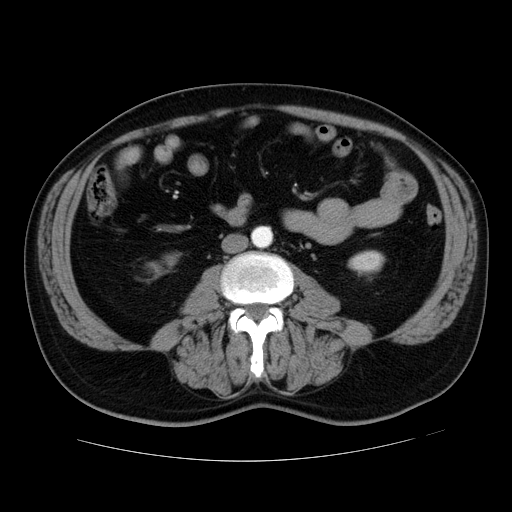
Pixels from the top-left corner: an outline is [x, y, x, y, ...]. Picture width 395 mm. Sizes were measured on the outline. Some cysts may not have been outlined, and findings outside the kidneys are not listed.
The right kidney is seen; outline [171, 253, 179, 253, 178, 259, 174, 265, 168, 266, 163, 264, 163, 271, 158, 275, 155, 275, 153, 273, 149, 271, 146, 266, 146, 263, 148, 262, 160, 262, 162, 257, 167, 254]. Left kidney: 30 mm in long axis; outline [366, 250, 374, 250, 380, 252, 384, 256, 385, 261, 381, 269, 374, 273, 366, 275, 359, 274, 347, 265, 350, 257].
Axial slice of a contrast-enhanced CT, soft-tissue window.